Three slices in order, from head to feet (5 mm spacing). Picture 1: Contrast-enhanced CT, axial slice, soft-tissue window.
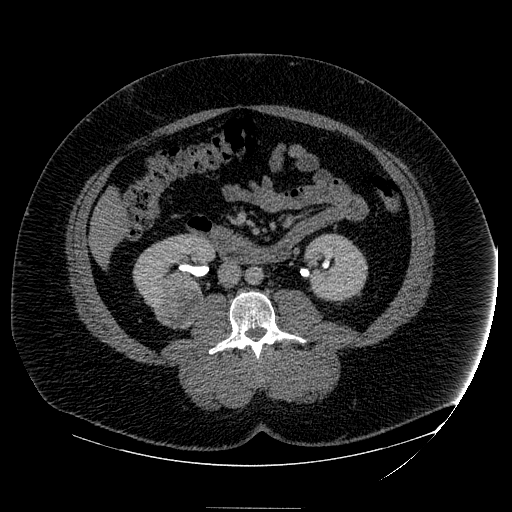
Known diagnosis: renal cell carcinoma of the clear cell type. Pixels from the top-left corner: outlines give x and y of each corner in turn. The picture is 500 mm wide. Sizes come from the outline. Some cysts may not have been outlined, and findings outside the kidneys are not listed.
- Right kidney: <outline>179 234 192 234 207 238 213 246 215 256 209 263 208 272 199 280 200 285 187 273 175 271 168 274 158 284 152 309 138 293 133 279 132 271 140 254 151 244</outline>
- Right renal mass: 58 × 50 mm; <outline>174 272 190 276 199 284 203 295 202 316 186 329 173 329 163 325 154 312 154 300 160 280</outline>
- Left kidney: 70 mm in long axis; <outline>322 234 338 234 352 241 360 249 368 267 365 283 359 295 342 301 320 299 310 289 306 266 303 260 310 241</outline>
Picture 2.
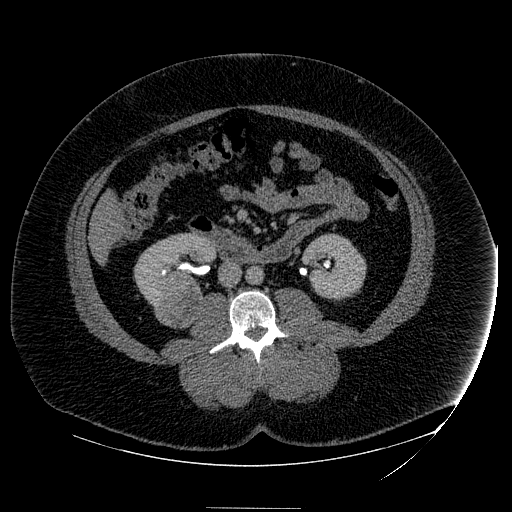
- Right kidney: <outline>190 232 209 237 216 251 210 271 202 276 177 269 159 280 151 306 134 279 134 267 140 253 173 234</outline>
- Right renal mass: 59 mm in long axis; <outline>175 270 187 272 196 279 203 298 202 316 190 326 181 329 160 323 154 314 153 304 159 280</outline>
- Left kidney: 69 × 59 mm; <outline>324 234 339 234 349 239 362 255 366 268 359 292 342 299 330 299 314 292 301 258 303 250 315 238</outline>
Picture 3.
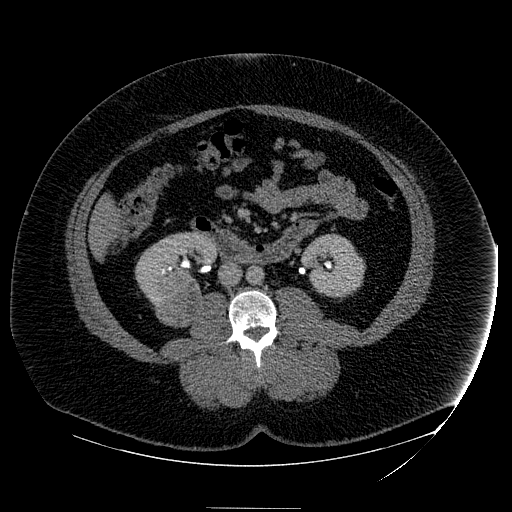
- Right kidney: <outline>197 231 208 234 216 248 216 258 210 271 199 273 193 258 189 257 192 264 191 273 175 269 161 277 155 285 151 304 135 278 135 266 141 253 170 234</outline>
- Right renal mass: 58 × 49 mm; <outline>174 270 185 270 192 274 199 285 203 297 203 308 200 316 191 321 189 326 176 328 164 325 156 316 154 308 155 289 161 277</outline>
- Left kidney: 67 × 60 mm; <outline>325 234 339 234 350 241 364 260 365 269 362 284 352 294 332 297 324 296 314 289 308 276 309 269 304 269 301 256 305 247 316 237</outline>